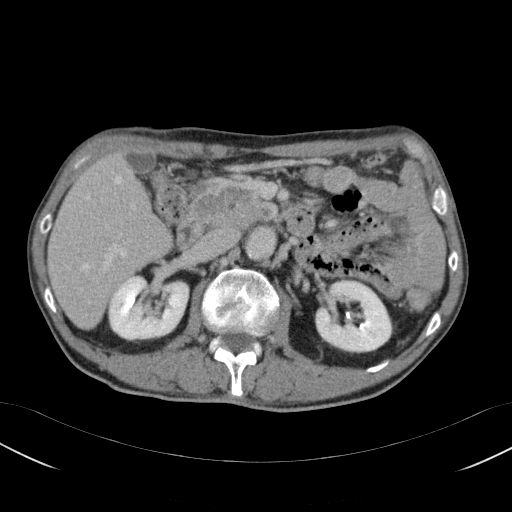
Axial slice of a contrast-enhanced CT, soft-tissue window.
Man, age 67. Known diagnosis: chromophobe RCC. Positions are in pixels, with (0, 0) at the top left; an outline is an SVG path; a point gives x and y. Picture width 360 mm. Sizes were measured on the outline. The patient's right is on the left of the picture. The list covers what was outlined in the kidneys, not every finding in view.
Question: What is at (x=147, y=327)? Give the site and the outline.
Answer: Right kidney, 6.3 × 4.8 cm; outline M140 275L148 283L152 278L165 277V283L182 280L188 285L189 296L180 320L172 332L156 338L129 340L115 334L109 323L108 309L113 293L131 276Z.
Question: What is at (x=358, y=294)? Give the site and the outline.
Answer: Left kidney, 5.7 cm in long axis; outline M337 280H354L367 286L377 294L390 319L391 332L389 339L377 349L365 352L344 351L332 346L320 337L315 321L316 311L323 293Z.